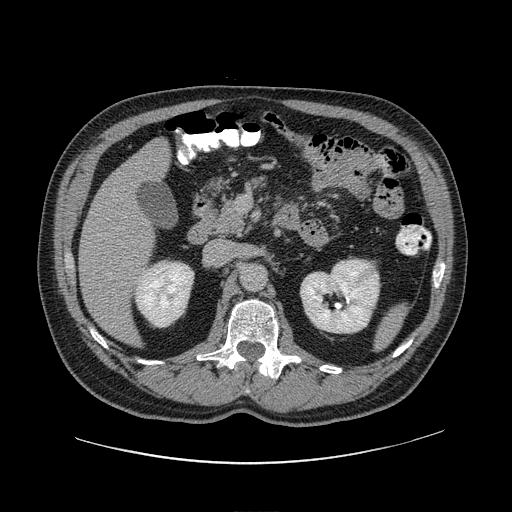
Picture 1: Axial slice of a delayed-phase CT, soft-tissue window (W 400, L 50).
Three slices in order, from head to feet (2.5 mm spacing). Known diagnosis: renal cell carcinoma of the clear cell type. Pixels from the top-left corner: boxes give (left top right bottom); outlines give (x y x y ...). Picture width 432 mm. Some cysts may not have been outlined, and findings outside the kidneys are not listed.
FINDINGS:
1. Right kidney: 61 × 48 mm, mean 150 HU; outline (157 260 179 260 188 264 194 273 184 315 171 325 154 327 140 314 134 301 137 279 143 269).
2. The picture shows the left kidney, 74 × 66 mm, about 145 HU; outline (359 258 372 260 373 265 376 266 379 272 379 297 367 325 352 333 336 333 318 329 309 320 302 306 300 285 304 276 314 271 329 273 332 265 340 260).
3. Edge of the tumor in the middle part of the left kidney: 5 × 4 mm; box (372 261 376 266).
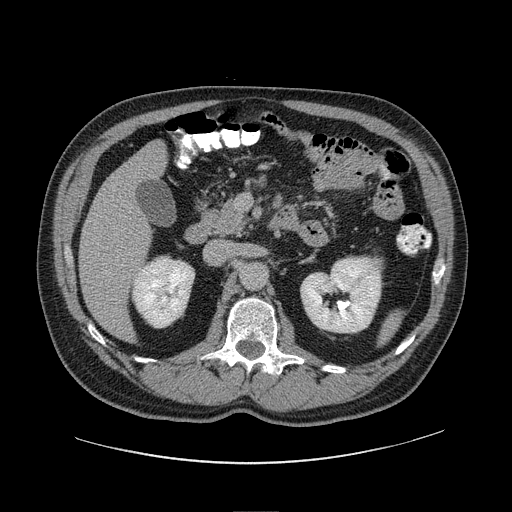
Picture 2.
FINDINGS:
1. Right kidney: 63 mm in long axis, averaging 150 HU; outline (158 255 167 255 187 262 194 269 195 277 183 316 165 327 156 328 146 323 132 301 132 286 140 268).
2. Left kidney: 74 mm in long axis, about 155 HU; outline (347 256 366 256 374 270 381 272 382 284 379 302 371 322 363 330 354 333 319 329 305 312 300 297 300 283 311 273 320 271 329 273 336 260).
3. The picture shows the outer part of the tumor in the middle part of the left kidney, 18 mm in long axis; outline (376 255 383 257 384 267 381 272 376 271 372 267 367 256).
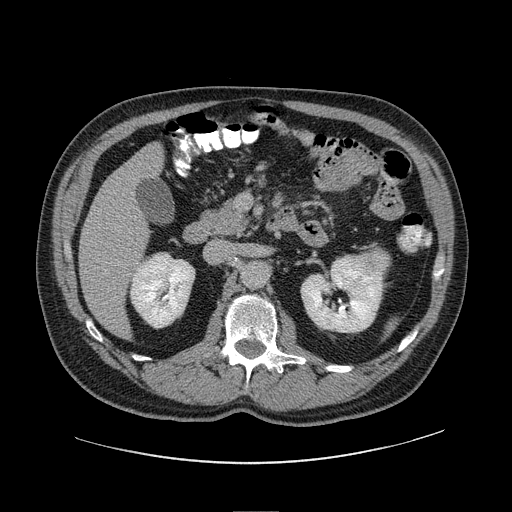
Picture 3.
FINDINGS:
1. The picture shows the right kidney, 66 mm in long axis, mean 150 HU; outline (156 252 167 252 174 258 187 260 195 269 195 277 182 315 168 325 155 328 136 312 130 298 132 276 143 260).
2. The left kidney is seen (74 mm in long axis, mean 140 HU); outline (362 253 368 274 384 277 382 298 373 321 363 331 354 333 320 329 305 311 300 296 301 284 309 275 322 272 323 268 329 269 332 261 338 257).
3. Outer part of the tumor in the middle part of the left kidney: 30 × 23 mm; outline (373 243 386 250 391 259 391 263 384 276 373 272 369 274 365 266 363 252 368 250).